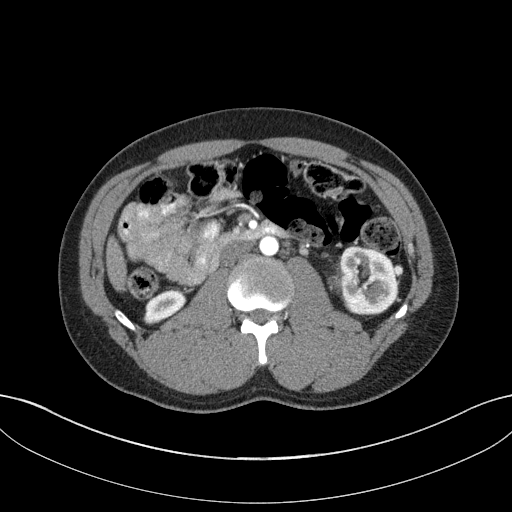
Picture 1: Arterial-phase CT, axial slice, soft-tissue window (W 400, L 40).
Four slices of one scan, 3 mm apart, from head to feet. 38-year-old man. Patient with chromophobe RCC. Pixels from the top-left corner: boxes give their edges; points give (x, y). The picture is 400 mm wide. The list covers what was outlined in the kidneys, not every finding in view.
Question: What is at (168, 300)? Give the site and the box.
Answer: Right kidney, 36 × 19 mm, mean 155 HU; box (left=144, top=291, right=184, bottom=323).
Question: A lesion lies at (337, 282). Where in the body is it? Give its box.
Answer: Outer part of the tumor in the left kidney, 15 mm in long axis; box (left=328, top=272, right=341, bottom=290).
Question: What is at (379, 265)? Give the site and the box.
Answer: Left kidney, 57 mm in long axis; box (left=339, top=246, right=397, bottom=314).
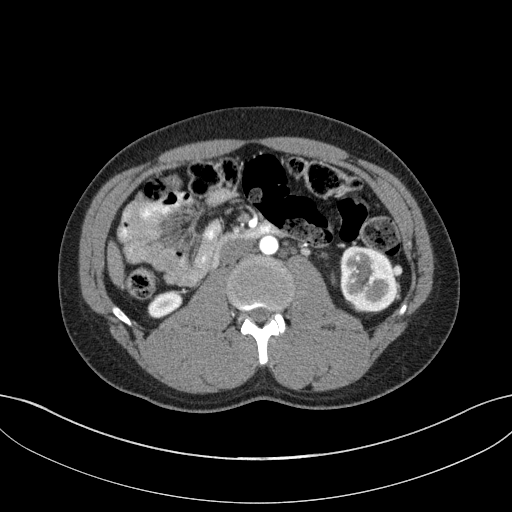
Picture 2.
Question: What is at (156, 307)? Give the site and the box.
Answer: Right kidney, 28 × 16 mm, about 180 HU; box (left=148, top=292, right=181, bottom=317).
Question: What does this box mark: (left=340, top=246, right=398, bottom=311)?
Answer: Left kidney, 56 mm in long axis.
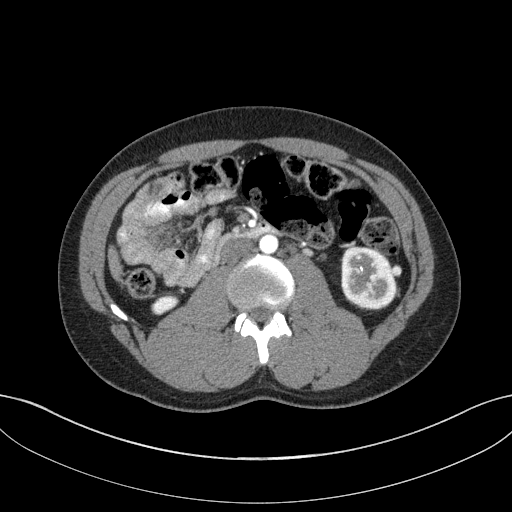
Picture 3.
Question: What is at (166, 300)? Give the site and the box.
Answer: Right kidney, 22 mm in long axis, averaging 195 HU; box (left=152, top=296, right=177, bottom=314).
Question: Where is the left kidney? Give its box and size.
Answer: Box (left=341, top=247, right=396, bottom=309), 54 × 43 mm.
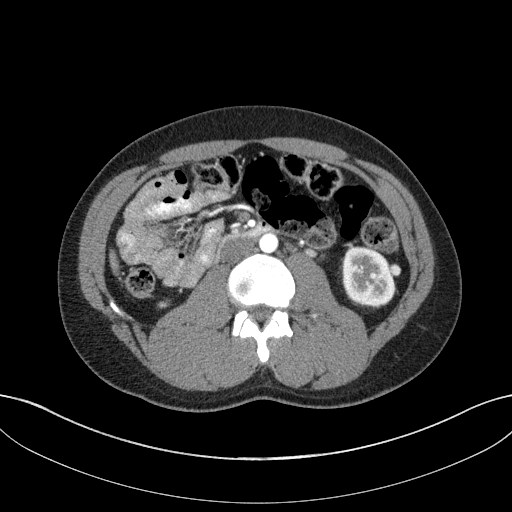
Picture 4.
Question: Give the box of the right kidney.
Answer: Box (left=159, top=301, right=166, bottom=306), 6 × 5 mm.
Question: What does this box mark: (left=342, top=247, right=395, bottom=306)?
Answer: Left kidney, 52 × 41 mm.